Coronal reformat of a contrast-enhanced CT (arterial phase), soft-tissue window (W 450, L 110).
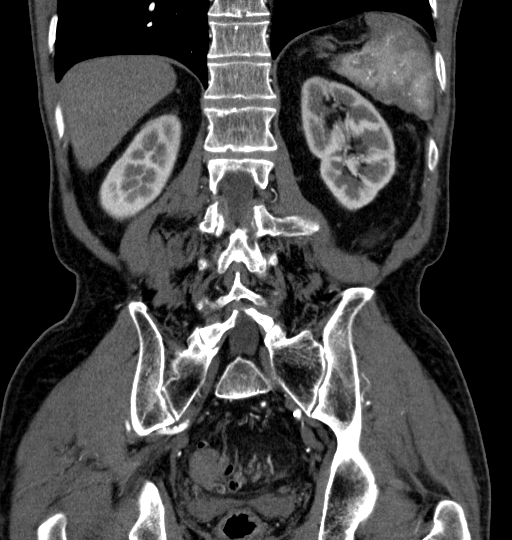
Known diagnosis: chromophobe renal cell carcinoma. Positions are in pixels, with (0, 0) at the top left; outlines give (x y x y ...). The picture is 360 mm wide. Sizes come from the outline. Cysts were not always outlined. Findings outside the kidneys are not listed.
- Right kidney: 84 mm in long axis; outline (164 115 175 116 180 123 180 137 169 177 156 198 127 218 114 218 100 204 99 192 102 180 147 121)
- Left kidney: 99 mm in long axis; outline (317 76 341 83 365 97 379 112 393 136 396 163 394 173 369 203 352 210 339 203 320 175 319 157 311 153 308 147 302 127 301 94 303 82 311 77)